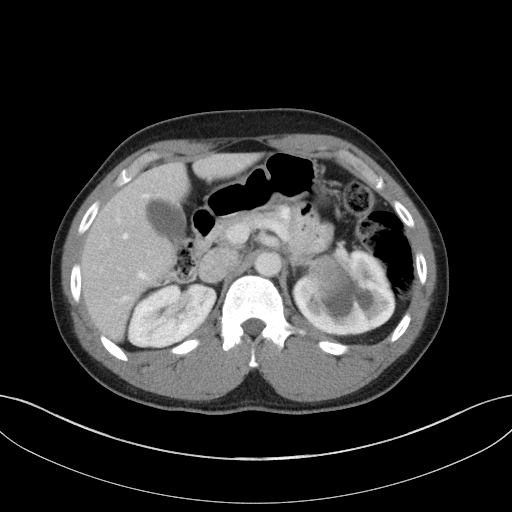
TECHNIQUE: Contrast-enhanced CT (venous phase), axial slice, soft-tissue window (W 400, L 50).
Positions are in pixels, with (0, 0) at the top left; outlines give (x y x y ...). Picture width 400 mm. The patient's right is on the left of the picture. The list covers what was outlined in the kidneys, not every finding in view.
FINDINGS:
1. Right kidney: 7.8 × 4.5 cm, about 165 HU; outline (195 283 211 287 215 290 216 299 204 322 179 342 165 347 139 347 128 339 128 328 134 307 152 292 172 284 180 286 182 290).
2. Mass in the left kidney (part 1 of 2): 5.0 × 3.0 cm, about 55 HU; outline (325 254 335 254 346 262 353 286 351 304 347 312 335 313 321 300 308 273 309 266 315 258).
3. A mass in the left kidney (part 2 of 2) is seen (1.7 × 1.5 cm); outline (364 289 370 290 372 294 372 305 368 309 360 308 355 296 357 292).
4. The picture shows the left kidney, mean 150 HU; outline (355 250 372 254 384 267 394 296 395 309 387 322 363 333 336 335 318 329 302 316 292 293 301 276 307 273 330 311 347 313 352 305 354 286 348 266 338 254).
IMPRESSION: Tissue diagnosis of the mass in the left kidney: chromophobe RCC.